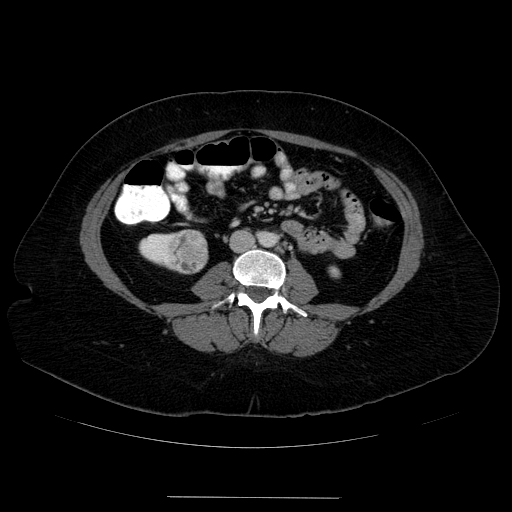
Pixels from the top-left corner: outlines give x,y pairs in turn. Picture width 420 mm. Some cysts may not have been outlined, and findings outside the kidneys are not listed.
[{"finding": "right kidney", "outline": "(182,230,173,239,170,246,170,262,176,271,146,260,138,250,139,242,150,234,171,233)"}, {"finding": "region outlined for the mass in the lower pole of the right kidney", "outline": "(183,230,199,231,207,242,208,260,197,272,178,272,171,262,172,242)"}, {"finding": "left kidney", "details": "13 × 10 mm", "outline": "(335,265,340,273,339,278,334,278,329,276,327,272,328,266)"}]
Tissue diagnosis of the mass in the lower pole of the right kidney: clear cell RCC.
Axial slice of a contrast-enhanced CT, soft-tissue window (W 450, L 110).